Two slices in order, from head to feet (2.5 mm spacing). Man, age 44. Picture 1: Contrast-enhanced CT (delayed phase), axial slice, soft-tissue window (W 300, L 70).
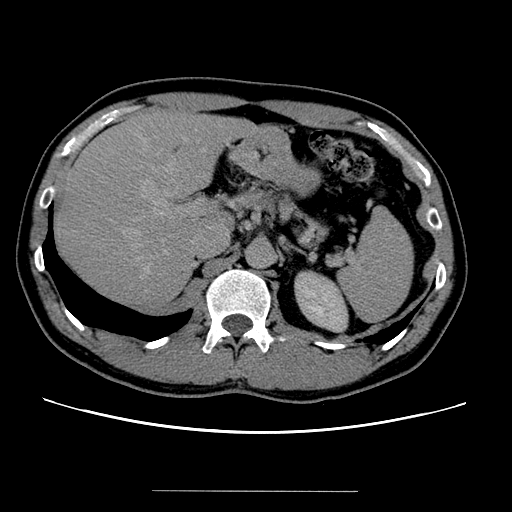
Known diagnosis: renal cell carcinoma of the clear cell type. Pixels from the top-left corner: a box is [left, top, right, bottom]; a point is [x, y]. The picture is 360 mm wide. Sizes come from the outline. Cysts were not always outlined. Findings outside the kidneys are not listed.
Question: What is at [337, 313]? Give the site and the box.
Answer: Left kidney, 53 mm in long axis, mean 105 HU; box [294, 270, 348, 332].
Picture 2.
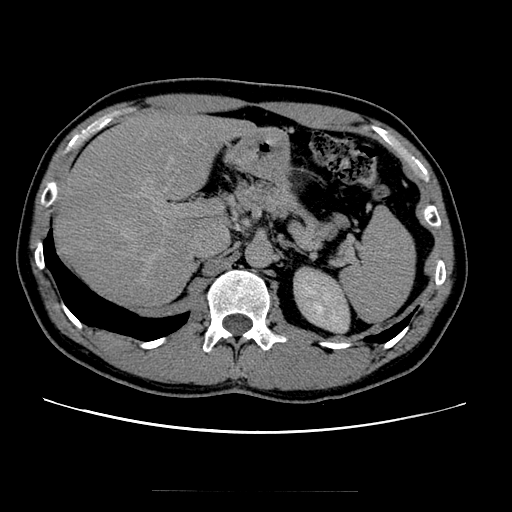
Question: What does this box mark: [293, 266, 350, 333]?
Answer: Left kidney, 56 × 34 mm, mean 110 HU.